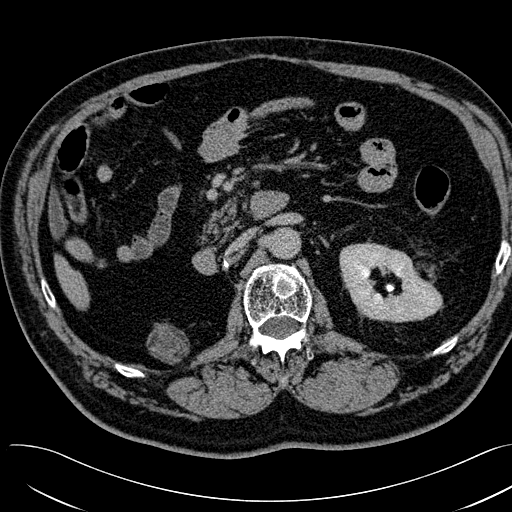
Picture 1: Delayed-phase CT, axial slice, soft-tissue window.
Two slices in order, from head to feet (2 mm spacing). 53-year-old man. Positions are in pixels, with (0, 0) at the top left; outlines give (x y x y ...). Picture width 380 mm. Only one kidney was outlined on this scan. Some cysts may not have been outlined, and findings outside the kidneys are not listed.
- Left kidney: 86 × 55 mm; outline (372 243 403 252 418 275 432 282 440 293 442 308 422 319 396 322 374 319 360 314 341 274 340 255 342 249 354 244)
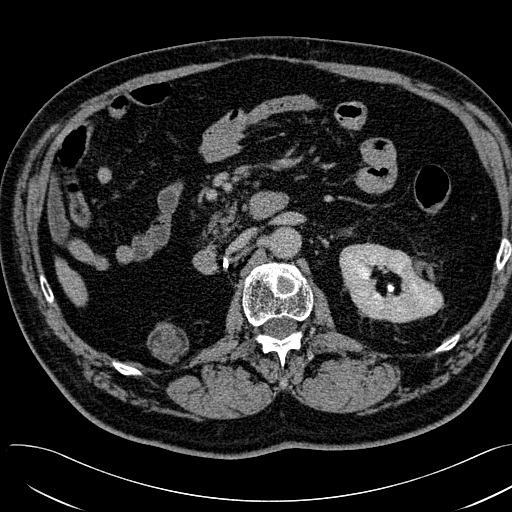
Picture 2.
- Left kidney: 86 × 55 mm; outline (369 243 403 252 411 259 412 271 425 280 434 282 441 291 443 306 433 314 404 322 377 319 361 314 344 284 340 265 342 251 352 245)